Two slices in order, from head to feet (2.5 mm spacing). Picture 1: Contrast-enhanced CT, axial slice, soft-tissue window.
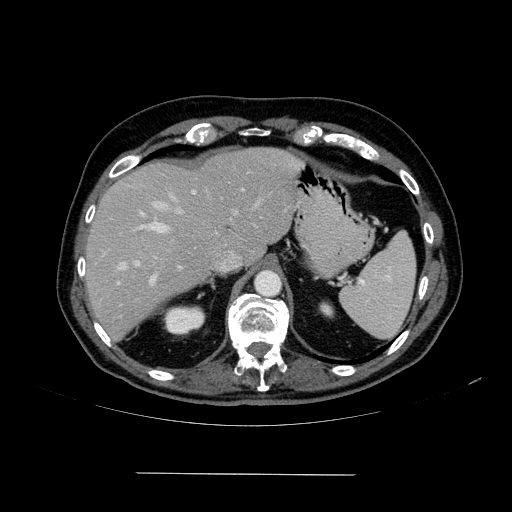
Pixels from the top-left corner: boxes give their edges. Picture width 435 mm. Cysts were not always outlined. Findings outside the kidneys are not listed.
FINDINGS:
1. The right kidney is seen (37 mm in long axis); box (left=163, top=305, right=205, bottom=335).
2. Left kidney: 16 × 10 mm; box (left=319, top=302, right=334, bottom=317).
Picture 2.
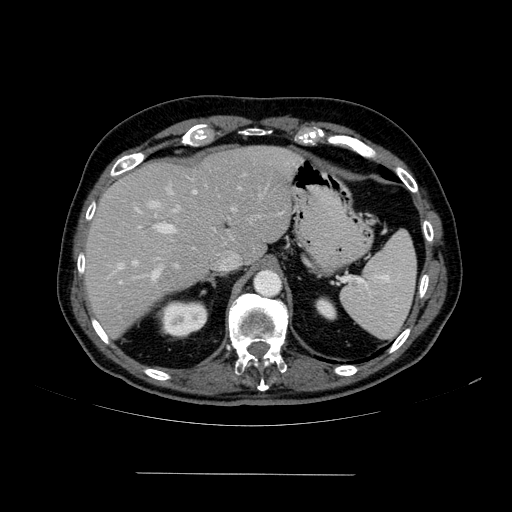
FINDINGS:
1. Right kidney: 43 mm in long axis; box (left=159, top=300, right=207, bottom=336).
2. The picture shows the left kidney, 23 × 14 mm; box (left=315, top=298, right=336, bottom=320).